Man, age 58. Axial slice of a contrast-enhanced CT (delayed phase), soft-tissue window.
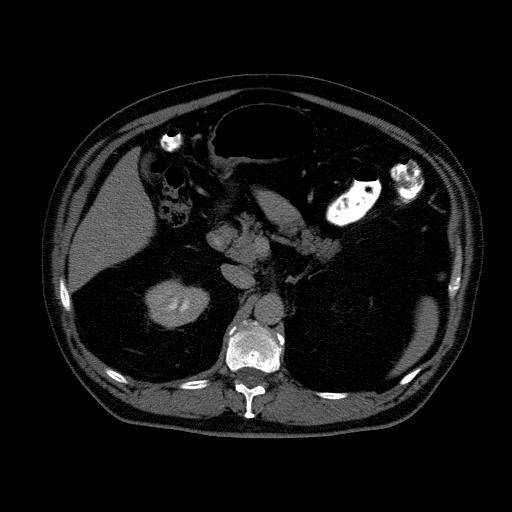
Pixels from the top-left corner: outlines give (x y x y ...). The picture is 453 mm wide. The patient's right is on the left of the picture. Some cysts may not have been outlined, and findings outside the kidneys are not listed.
- Right kidney: 5.7 cm in long axis; outline (178 279 186 287 199 287 208 292 207 307 196 319 167 328 153 321 148 315 146 292 162 281)